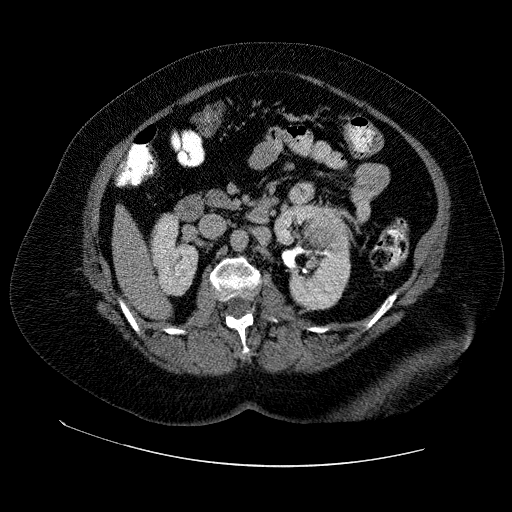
Picture 1: Contrast-enhanced CT (delayed phase), axial slice, soft-tissue window (W 400, L 90).
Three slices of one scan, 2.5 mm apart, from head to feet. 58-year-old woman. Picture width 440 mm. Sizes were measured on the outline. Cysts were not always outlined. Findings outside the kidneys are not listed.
FINDINGS:
1. The picture shows the right kidney, 72 mm in long axis, averaging 150 HU.
2. The picture shows the left kidney.
3. The picture shows the edge of the left renal mass, 44 × 36 mm.
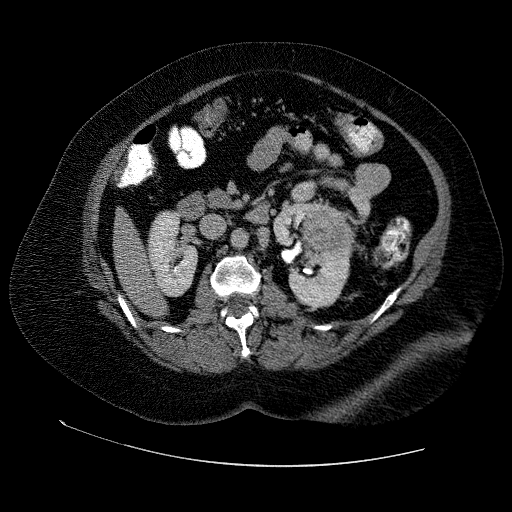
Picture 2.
FINDINGS:
1. The picture shows the right kidney, 76 × 42 mm, averaging 145 HU.
2. The picture shows the left kidney.
3. Edge of the left renal mass: 54 × 44 mm.
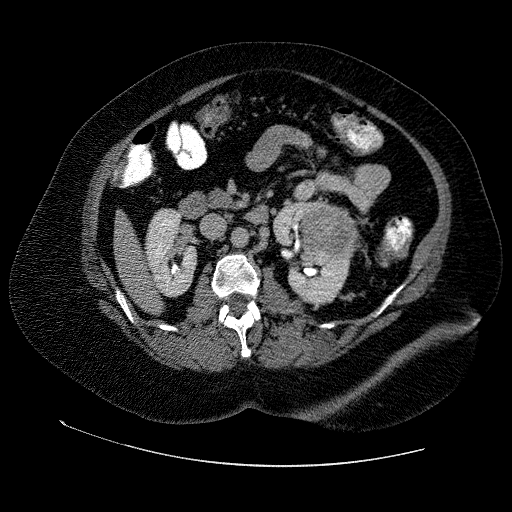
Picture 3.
FINDINGS:
1. Right kidney: 77 mm in long axis.
2. Left kidney.
3. A left renal mass is seen (57 × 49 mm, about 95 HU).
IMPRESSION: The left renal mass proved to be clear cell RCC.